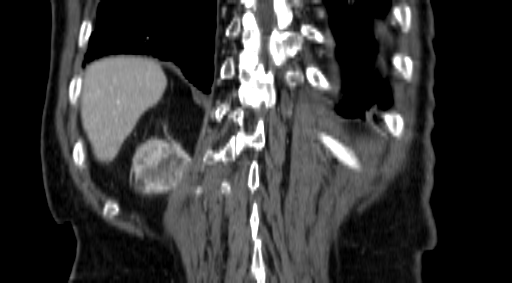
TECHNIQUE: Coronal reformat of a contrast-enhanced CT, soft-tissue window.
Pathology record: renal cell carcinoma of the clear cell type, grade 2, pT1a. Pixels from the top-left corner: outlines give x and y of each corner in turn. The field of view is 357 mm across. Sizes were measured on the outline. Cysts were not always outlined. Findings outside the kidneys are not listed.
FINDINGS: A tumor in the middle part of the right kidney is seen (4.5 × 3.9 cm); <outline>152 137 178 144 190 158 189 167 179 185 167 192 139 192 133 185 131 166 134 151 139 144</outline>.